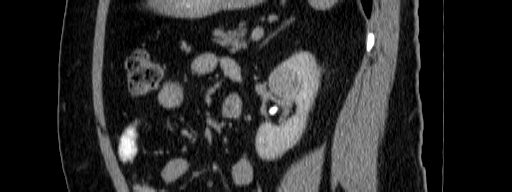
TECHNIQUE: Sagittal reformat of a contrast-enhanced CT, soft-tissue window (W 360, L 60).
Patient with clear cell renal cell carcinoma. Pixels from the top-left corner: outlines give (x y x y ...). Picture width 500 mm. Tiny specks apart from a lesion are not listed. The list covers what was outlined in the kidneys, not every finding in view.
FINDINGS:
1. Mass in the upper pole of the left kidney: 38 mm in long axis; outline (284 61 296 67 302 74 303 80 302 86 299 92 289 99 281 99 275 96 270 91 268 85 268 77 270 72).
2. The picture shows the left kidney, outline (297 51 308 51 316 59 322 70 306 127 297 142 283 155 273 160 264 160 258 155 255 147 256 133 261 123 266 120 277 124 283 111 282 107 274 101 272 93 281 100 290 100 299 92 304 82 303 75 296 67 285 59).